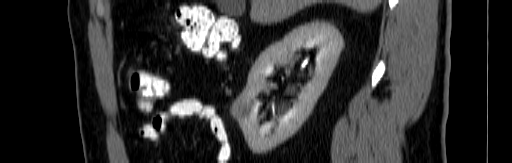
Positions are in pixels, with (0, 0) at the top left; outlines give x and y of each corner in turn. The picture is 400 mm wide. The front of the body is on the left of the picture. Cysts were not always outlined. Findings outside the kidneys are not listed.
| Finding | Details | Position |
|---|---|---|
| Tumor in the right kidney | 22 mm in long axis | <outline>238 96 252 99 254 102 253 115 243 120 236 120 230 113 230 106 233 100</outline> |
| Right kidney | – | <outline>315 19 333 23 342 35 344 46 311 115 293 136 268 152 252 152 238 123 251 117 255 111 253 99 240 94 244 88 253 62 272 42 279 40 296 26</outline> |
Tissue diagnosis of the tumor in the right kidney: clear cell renal cell carcinoma.
Sagittal reformat of a contrast-enhanced CT (delayed phase), soft-tissue window.